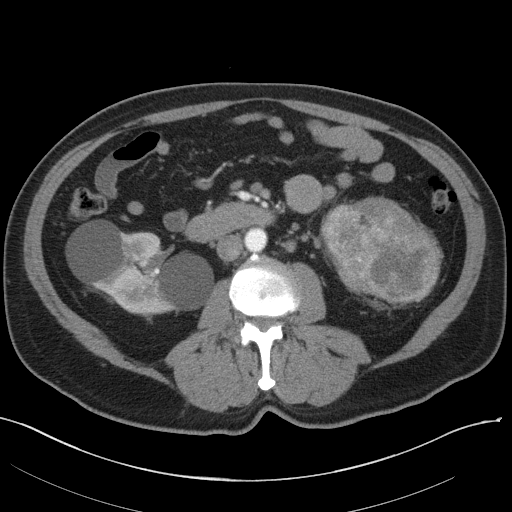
Picture 1: Contrast-enhanced CT, axial slice, soft-tissue window (W 400, L 40).
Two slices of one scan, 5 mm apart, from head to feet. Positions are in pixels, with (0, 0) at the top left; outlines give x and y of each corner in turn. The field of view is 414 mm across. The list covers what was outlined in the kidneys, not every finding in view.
Cyst in the middle part of the right kidney (no. 1): 5.4 × 5.0 cm, about 0 HU; <outline>96 220 107 221 120 231 125 262 115 275 87 284 72 271 66 253 67 243 81 225</outline>. Right kidney: mean 80 HU; <outline>121 232 152 233 159 237 162 249 170 250 159 271 157 291 161 300 178 310 147 315 131 313 108 294 91 285 116 275 124 265 126 253</outline>. The picture shows a cyst in the middle part of the right kidney (no. 2), 4.8 × 4.5 cm, mean 0 HU; <outline>183 252 196 255 208 263 213 283 209 299 197 308 187 310 177 309 162 300 158 291 163 264</outline>. A mass in the left kidney is seen (10.6 × 8.0 cm, averaging 55 HU); <outline>369 197 390 199 430 231 441 250 439 273 428 295 417 301 392 303 372 294 350 290 340 279 321 235 322 221 327 212 340 204 351 204</outline>.
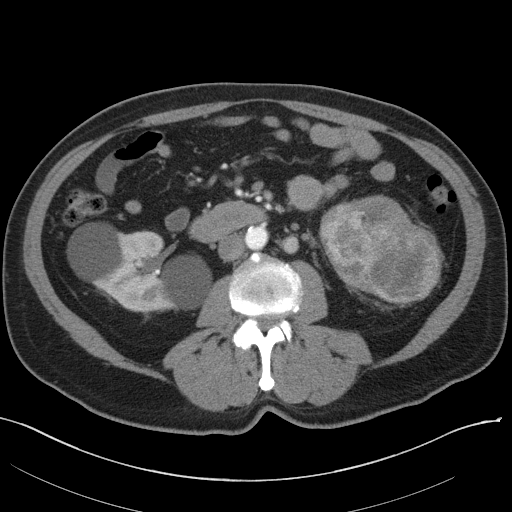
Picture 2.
Cyst in the middle part of the right kidney (no. 1): 4.9 × 4.7 cm, mean 0 HU; <outline>103 223 110 225 118 232 123 262 121 267 113 274 91 282 77 275 71 266 67 251 71 236 79 227 84 224</outline>. The right kidney is seen (mean 90 HU); <outline>149 231 161 237 164 249 170 251 161 263 160 293 163 298 171 302 176 308 146 313 132 311 123 307 93 284 96 280 113 274 121 266 124 257 119 232 129 234</outline>. A cyst in the middle part of the right kidney (no. 2) is seen (4.6 × 4.2 cm, about 0 HU); <outline>179 256 198 256 210 271 211 288 206 299 198 306 187 309 177 308 162 296 160 278 163 267 166 263</outline>. A mass in the left kidney is seen (10.8 cm in long axis, averaging 50 HU); <outline>381 195 394 200 412 223 429 230 435 237 443 257 438 284 423 299 406 303 383 300 373 293 347 287 330 262 319 235 325 212 341 202</outline>.
Pathology of the mass in the left kidney: clear cell RCC.